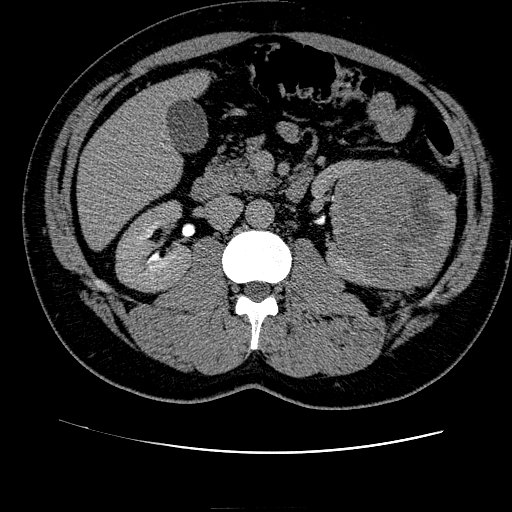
Delayed-phase CT, axial slice, soft-tissue window (W 300, L 70), mean of 5 thin slices.
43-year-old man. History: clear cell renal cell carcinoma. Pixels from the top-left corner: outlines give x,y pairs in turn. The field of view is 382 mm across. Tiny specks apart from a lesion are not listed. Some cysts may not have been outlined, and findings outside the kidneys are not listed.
The right kidney is seen (7.4 × 5.5 cm, averaging 90 HU); outline (176,200,181,205,181,217,167,235,159,253,164,255,166,247,182,237,183,228,186,239,184,244,191,252,190,265,175,284,165,290,148,293,128,286,119,280,115,269,119,241,139,215,161,203). Left kidney (part 1 of 2): mean 80 HU; outline (359,160,337,180,331,192,332,201,326,202,319,213,326,214,325,222,319,223,319,214,312,206,314,198,311,188,315,177,336,162). The picture shows the left kidney (part 2 of 2), outline (328,235,334,241,339,256,351,268,357,280,363,284,342,277,329,265,326,258). The picture shows a tumor in the left kidney, 10.6 cm in long axis, about 55 HU; outline (360,160,404,161,434,176,445,190,455,197,455,221,451,244,441,266,429,283,416,285,406,291,366,285,357,280,351,268,339,255,333,237,330,214,334,189,339,177).